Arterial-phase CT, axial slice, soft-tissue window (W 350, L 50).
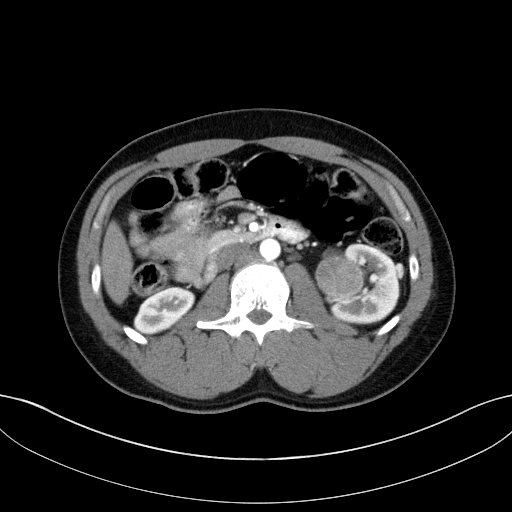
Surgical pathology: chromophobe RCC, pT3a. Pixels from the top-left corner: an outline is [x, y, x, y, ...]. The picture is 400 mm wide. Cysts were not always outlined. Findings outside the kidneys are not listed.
FINDINGS:
1. The picture shows the right kidney, 5.3 cm in long axis; outline [170, 287, 179, 287, 193, 294, 194, 300, 191, 308, 168, 328, 154, 333, 145, 333, 134, 326, 133, 321, 141, 303, 157, 292].
2. Mass in the left kidney: 4.2 × 3.5 cm, mean 80 HU; outline [326, 252, 342, 253, 353, 260, 361, 271, 363, 283, 352, 298, 329, 301, 325, 299, 318, 287, 315, 273].
3. Left kidney: outline [356, 243, 384, 252, 396, 265, 399, 293, 396, 305, 383, 319, 372, 323, 349, 323, 334, 317, 330, 310, 328, 301, 352, 299, 364, 283, 361, 270, 342, 252, 349, 245].